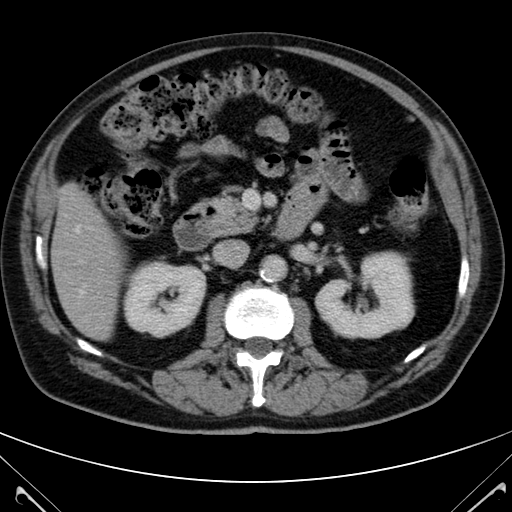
Picture 1: Axial slice of a contrast-enhanced CT (venous phase), soft-tissue window (W 350, L 50).
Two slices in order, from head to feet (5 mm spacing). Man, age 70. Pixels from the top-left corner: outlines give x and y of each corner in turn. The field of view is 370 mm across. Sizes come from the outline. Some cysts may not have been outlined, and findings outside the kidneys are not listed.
The right kidney is seen (67 × 56 mm, mean 110 HU); <outline>158 259 175 266 191 265 199 269 206 278 206 291 192 322 162 337 139 332 130 327 123 316 122 299 130 272 140 264</outline>. The picture shows the left kidney, 77 mm in long axis, averaging 105 HU; <outline>391 250 405 254 408 258 415 307 411 322 402 329 374 338 350 338 335 334 315 307 315 296 321 287 332 279 345 277 346 270 350 268 358 275 362 258 369 253</outline>.
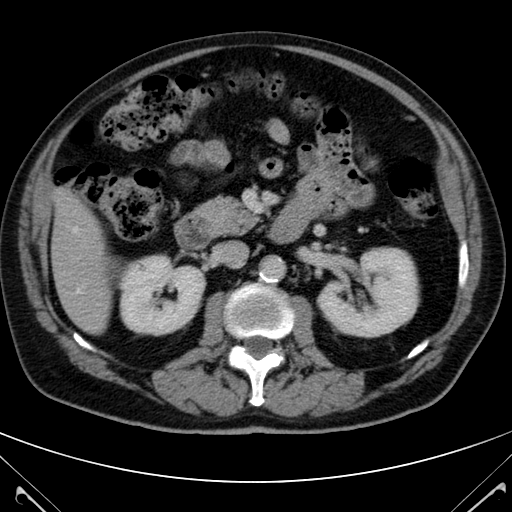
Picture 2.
Outer part of the right renal cyst: 24 mm in long axis; <outline>109 256 119 257 128 263 128 268 118 287 110 286 104 273</outline>. The picture shows the right kidney, 69 × 59 mm, averaging 110 HU; <outline>154 254 165 254 176 267 190 265 200 269 206 284 197 311 184 327 161 335 140 334 128 329 120 318 118 288 129 263</outline>. The picture shows the left kidney, 78 mm in long axis; <outline>394 247 406 250 413 260 419 286 419 300 413 318 393 331 375 337 356 336 335 331 325 320 317 304 317 298 324 285 336 279 337 274 353 262 358 262 360 255 369 249</outline>.